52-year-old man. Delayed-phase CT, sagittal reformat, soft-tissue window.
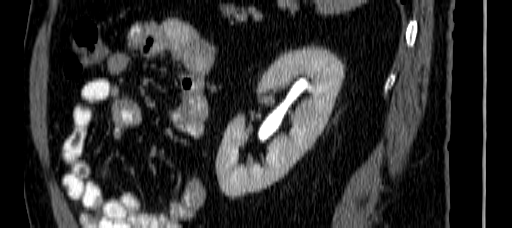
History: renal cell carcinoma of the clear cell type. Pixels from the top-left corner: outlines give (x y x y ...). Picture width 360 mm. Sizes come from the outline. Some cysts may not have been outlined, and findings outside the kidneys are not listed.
The left kidney is seen; outline (302 46 322 46 332 50 342 61 345 72 329 120 314 145 284 177 269 187 246 192 238 198 229 198 220 187 215 170 215 157 225 129 232 118 238 114 243 114 247 124 251 120 250 111 256 113 259 111 264 117 272 109 262 105 256 99 256 90 261 74 286 50 297 50).